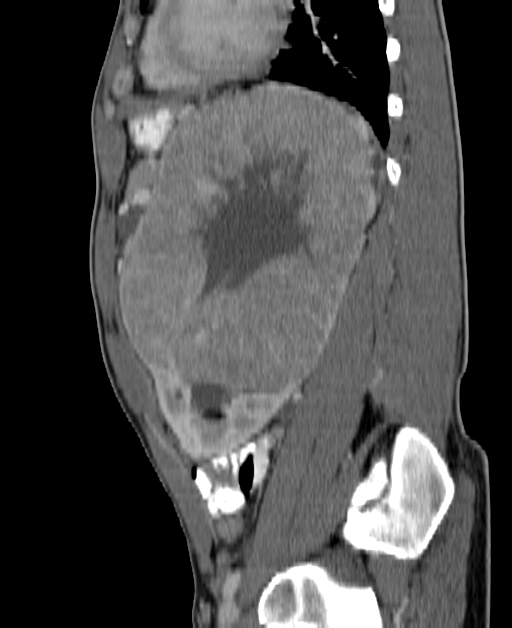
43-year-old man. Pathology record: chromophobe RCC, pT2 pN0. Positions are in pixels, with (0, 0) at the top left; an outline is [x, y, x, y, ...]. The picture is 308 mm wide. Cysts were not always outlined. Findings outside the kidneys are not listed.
Left kidney: outline [161, 374, 167, 379, 179, 379, 191, 385, 194, 402, 206, 410, 205, 416, 210, 419, 221, 417, 217, 405, 225, 402, 229, 395, 238, 389, 260, 389, 269, 394, 277, 392, 281, 389, 292, 390, 261, 432, 226, 453, 215, 453, 208, 458, 193, 458, 179, 446, 161, 412, 153, 376]. The region outlined for the tumor in the left kidney is seen; outline [268, 80, 274, 80, 282, 85, 301, 85, 305, 89, 316, 90, 320, 93, 344, 101, 362, 116, 372, 130, 372, 143, 375, 151, 372, 160, 375, 171, 374, 186, 378, 197, 370, 211, 365, 231, 367, 237, 360, 257, 349, 275, 327, 342, 316, 366, 296, 387, 281, 388, 273, 393, 265, 392, 260, 388, 238, 388, 229, 395, 224, 402, 215, 407, 205, 408, 194, 401, 191, 385, 179, 378, 168, 378, 161, 374, 152, 372, 138, 357, 128, 337, 122, 318, 118, 265, 128, 240, 153, 202, 153, 186, 158, 178, 162, 150, 179, 116, 197, 108, 206, 100, 214, 99, 225, 90, 247, 90].
Sagittal reformat of a contrast-enhanced CT, soft-tissue window.